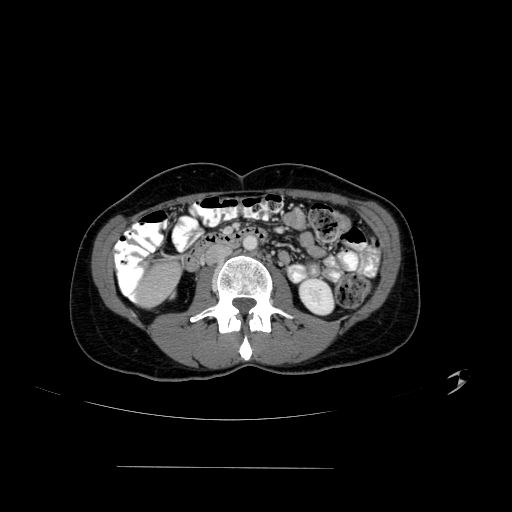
Picture 1: Contrast-enhanced CT (venous phase), axial slice, soft-tissue window (W 400, L 90).
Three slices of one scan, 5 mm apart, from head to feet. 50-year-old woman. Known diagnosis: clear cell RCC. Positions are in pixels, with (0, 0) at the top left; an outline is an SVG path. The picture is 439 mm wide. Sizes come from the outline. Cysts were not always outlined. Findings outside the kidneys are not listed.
The left kidney is seen (36 × 28 mm, about 220 HU); outline M310 278H316L328 283L331 289L334 304L331 312L325 315H319L308 310L300 300L298 293V287L300 283Z.
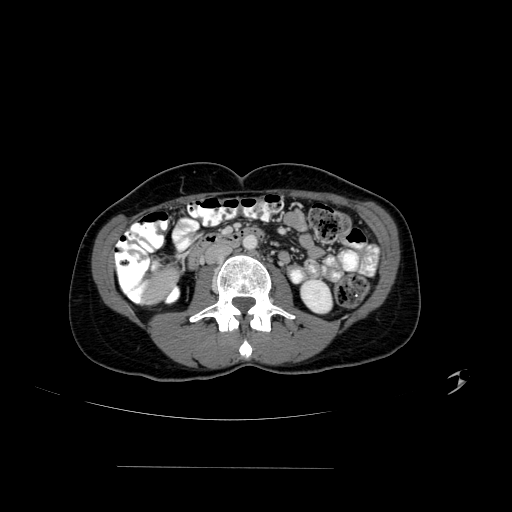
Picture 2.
The left kidney is seen (34 × 26 mm, averaging 225 HU); outline M311 279L323 281L331 292V310L325 313H318L310 310L300 296V285L305 281Z.
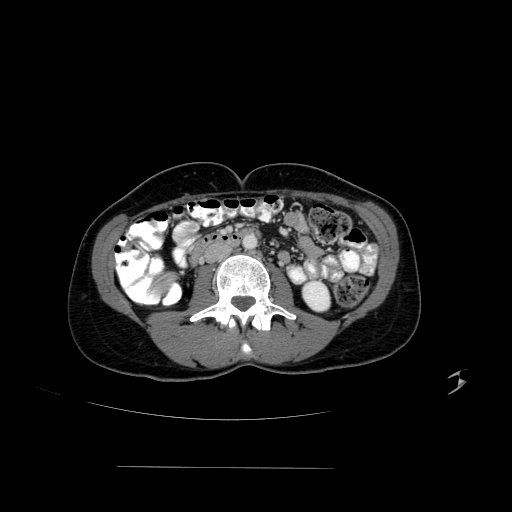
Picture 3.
The left kidney is seen (31 × 24 mm, about 225 HU); outline M311 281H319L324 283L329 291L331 301L328 310L315 311L312 310L304 303L301 292L304 283Z.